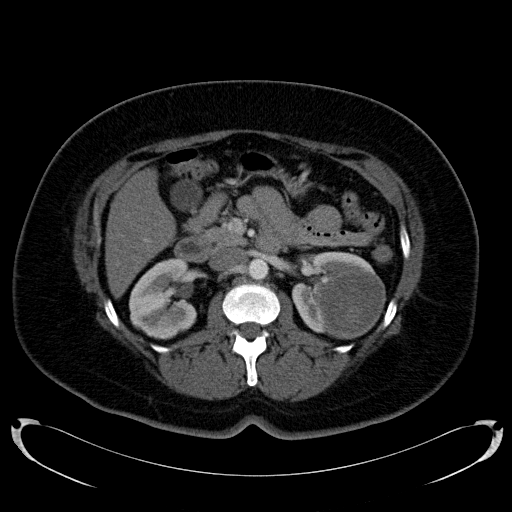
Axial slice of a contrast-enhanced CT, soft-tissue window.
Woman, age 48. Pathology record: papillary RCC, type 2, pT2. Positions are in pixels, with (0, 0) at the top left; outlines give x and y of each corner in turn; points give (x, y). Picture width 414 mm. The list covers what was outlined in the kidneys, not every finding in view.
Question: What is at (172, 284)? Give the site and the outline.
Answer: Right kidney, 6.8 × 5.7 cm; <outline>179 259 186 262 192 291 186 300 194 307 196 318 192 326 171 338 157 339 148 336 132 324 129 308 130 295 140 277 156 263</outline>.
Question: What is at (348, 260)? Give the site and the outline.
Answer: Left kidney; <outline>326 251 347 252 362 257 370 263 375 274 360 267 350 267 328 276 317 288 316 301 325 332 315 332 302 321 291 294 294 284 307 283 305 277 300 275 304 258</outline>.
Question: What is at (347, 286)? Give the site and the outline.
Answer: Mass in the left kidney, 6.2 × 5.4 cm; <outline>350 268 360 268 377 275 385 291 382 311 374 326 361 335 350 339 330 336 323 326 316 296 317 288 329 276</outline>.